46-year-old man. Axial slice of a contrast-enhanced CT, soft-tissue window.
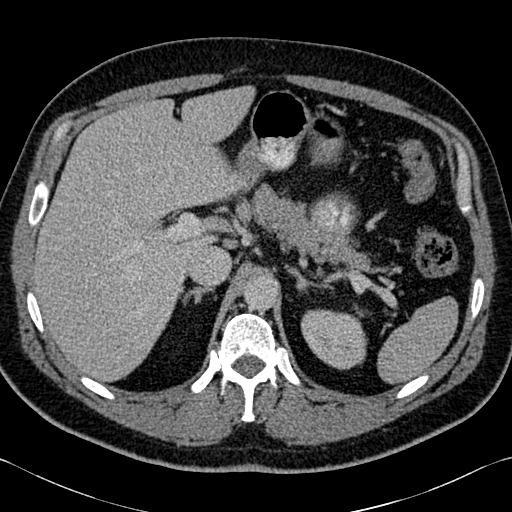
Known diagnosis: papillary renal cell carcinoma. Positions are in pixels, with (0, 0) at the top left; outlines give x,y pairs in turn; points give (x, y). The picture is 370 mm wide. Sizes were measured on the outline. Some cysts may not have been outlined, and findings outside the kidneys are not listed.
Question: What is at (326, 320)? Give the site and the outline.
Answer: Left kidney, 55 mm in long axis; outline (319,308,353,315,359,321,366,340,362,363,349,368,339,368,314,355,301,329,304,312).